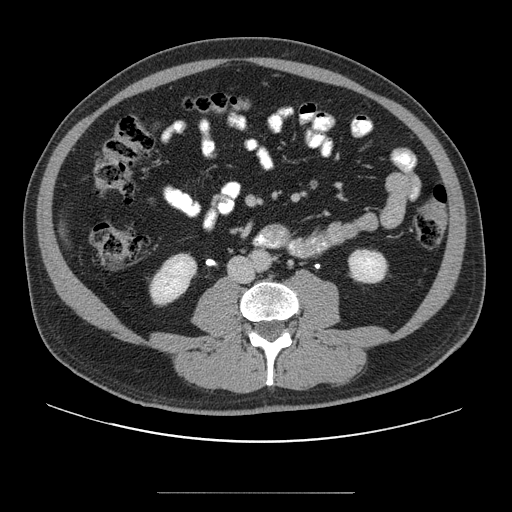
Picture 1: Axial slice of a contrast-enhanced CT, soft-tissue window.
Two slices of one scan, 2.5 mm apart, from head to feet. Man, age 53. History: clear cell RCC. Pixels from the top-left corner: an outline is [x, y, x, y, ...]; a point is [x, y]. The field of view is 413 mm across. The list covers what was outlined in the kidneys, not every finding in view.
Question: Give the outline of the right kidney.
Answer: Outline [179, 253, 190, 254, 196, 263, 196, 270, 185, 292, 165, 305, 153, 304, 149, 286, 154, 274, 166, 259], 50 mm in long axis.
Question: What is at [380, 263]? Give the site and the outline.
Answer: Left kidney, 33 × 28 mm; outline [357, 249, 369, 249, 379, 252, 384, 256, 387, 263, 387, 271, 384, 277, 380, 281, 375, 283, 362, 283, 354, 280, 349, 273, 350, 269, 348, 263, 348, 259, 352, 251].
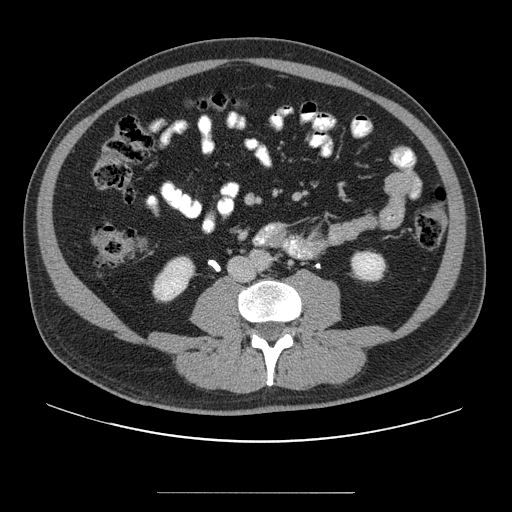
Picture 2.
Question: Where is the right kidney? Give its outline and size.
Answer: Outline [180, 256, 186, 256, 191, 259, 194, 265, 194, 272, 185, 290, 169, 301, 156, 301, 152, 291, 153, 282, 166, 262], 45 × 24 mm.
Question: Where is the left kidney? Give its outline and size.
Answer: Outline [369, 250, 381, 254, 385, 261, 386, 267, 381, 279, 377, 281, 366, 282, 352, 276, 351, 258, 355, 251], 30 mm in long axis.